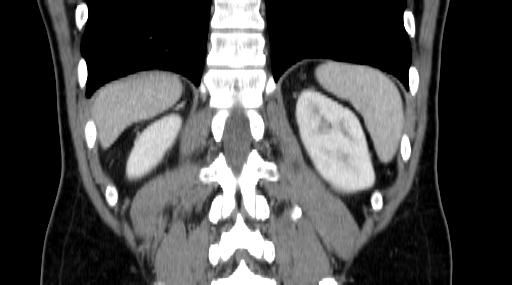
Coronal reformat of a contrast-enhanced CT, soft-tissue window (W 360, L 60).
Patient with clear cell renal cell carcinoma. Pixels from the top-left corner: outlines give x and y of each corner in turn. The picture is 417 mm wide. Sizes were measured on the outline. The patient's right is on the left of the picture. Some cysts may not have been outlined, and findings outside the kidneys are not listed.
The picture shows the right kidney, <outline>169 113 178 114 181 121 179 131 161 161 143 176 130 179 126 173 126 162 135 138 155 120</outline>. The left kidney is seen (9.7 cm in long axis); <outline>304 89 314 89 352 111 365 135 374 172 373 183 367 189 353 192 335 189 310 159 299 134 296 114 297 98</outline>.